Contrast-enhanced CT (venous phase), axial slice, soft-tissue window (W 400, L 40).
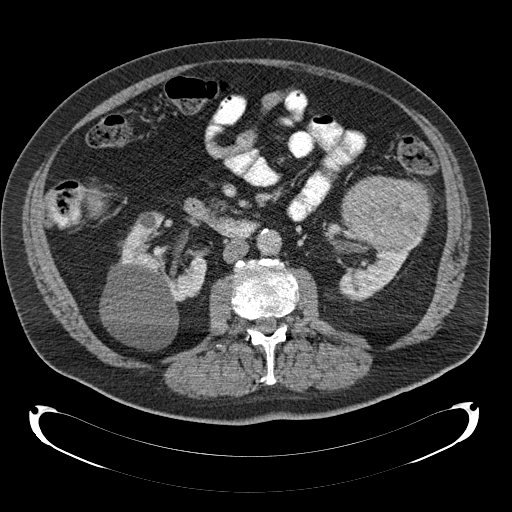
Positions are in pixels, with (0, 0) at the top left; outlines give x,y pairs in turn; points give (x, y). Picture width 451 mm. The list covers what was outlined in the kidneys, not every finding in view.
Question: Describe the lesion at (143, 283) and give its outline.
Answer: Right renal cyst, 8.6 × 6.8 cm, mean 20 HU; outline (119,261,150,267,167,279,174,297,178,322,173,338,165,346,148,350,128,345,111,335,102,323,99,310,108,273).
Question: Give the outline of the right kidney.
Answer: Outline (153,211,163,215,163,220,157,229,160,233,149,240,150,244,146,251,151,253,156,246,168,246,163,256,163,270,167,274,169,274,175,259,175,245,179,241,182,245,177,258,178,261,175,278,183,272,193,259,189,252,200,252,206,262,203,283,196,295,176,301,164,275,144,264,120,261,124,239,137,220,141,226,150,229,157,222,150,212).
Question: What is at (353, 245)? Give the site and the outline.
Answer: Left kidney (part 1 of 2); outline (347,230,352,233,354,237,359,241,364,243,364,244,368,244,372,247,363,252,352,251,346,252,339,249,339,245,341,242,346,241,353,243,359,242,356,240,348,238,344,236,343,232).
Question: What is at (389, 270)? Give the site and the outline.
Answer: Left kidney (part 2 of 2), about 110 HU; outline (415,246,392,280,373,295,363,300,353,300,340,291,339,283,346,267,358,267,364,260,373,262,376,250,396,252).
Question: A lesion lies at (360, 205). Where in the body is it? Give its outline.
Answer: Tumor in the left kidney, 8.3 cm in long axis, averaging 80 HU; outline (372,175,419,181,426,185,430,190,432,207,429,222,421,241,416,245,396,251,391,249,379,250,359,241,342,223,342,199,347,190,358,181).
Tissue diagnosis of the tumor in the left kidney: renal cell carcinoma of the clear cell type.